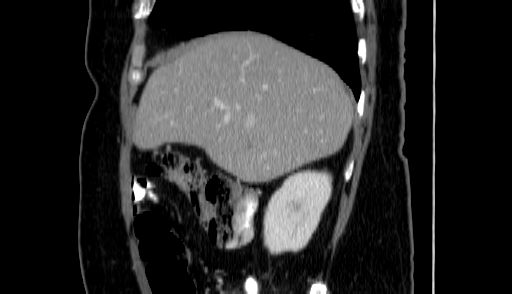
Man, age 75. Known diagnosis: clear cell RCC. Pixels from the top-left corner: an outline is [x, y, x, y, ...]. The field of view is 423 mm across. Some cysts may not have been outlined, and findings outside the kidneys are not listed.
The right kidney is seen (8.5 × 4.7 cm); outline [298, 170, 327, 170, 332, 176, 332, 190, 318, 226, 305, 247, 299, 251, 285, 251, 281, 254, 268, 253, 262, 241, 262, 219, 271, 194, 288, 175].
Contrast-enhanced CT, sagittal reformat, soft-tissue window (W 400, L 90).